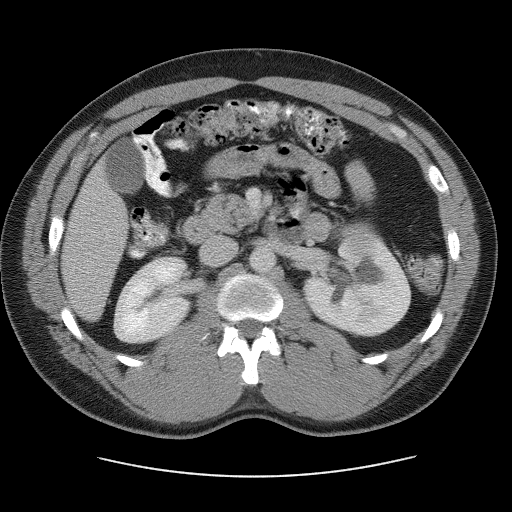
Picture 1: Contrast-enhanced CT, axial slice, soft-tissue window.
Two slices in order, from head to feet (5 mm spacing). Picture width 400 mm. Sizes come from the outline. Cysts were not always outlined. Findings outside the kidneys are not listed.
The right kidney is seen (80 × 53 mm). The picture shows the edge of the left renal mass, 14 mm in long axis. The left kidney is seen (86 mm in long axis).
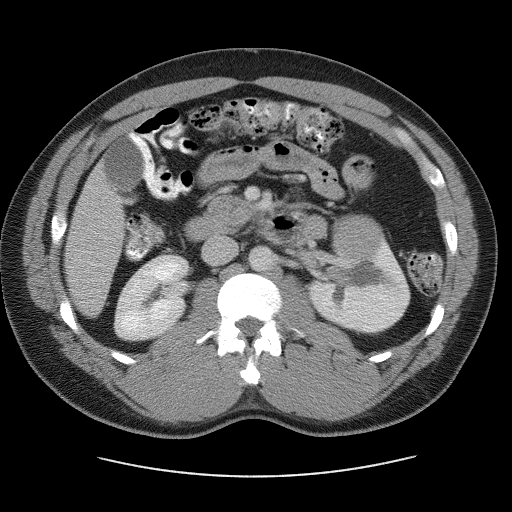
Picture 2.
Right kidney: 80 × 51 mm. A left renal mass is seen (40 mm in long axis). The picture shows the left kidney, 82 × 78 mm.
Pathology of the left renal mass: papillary RCC.